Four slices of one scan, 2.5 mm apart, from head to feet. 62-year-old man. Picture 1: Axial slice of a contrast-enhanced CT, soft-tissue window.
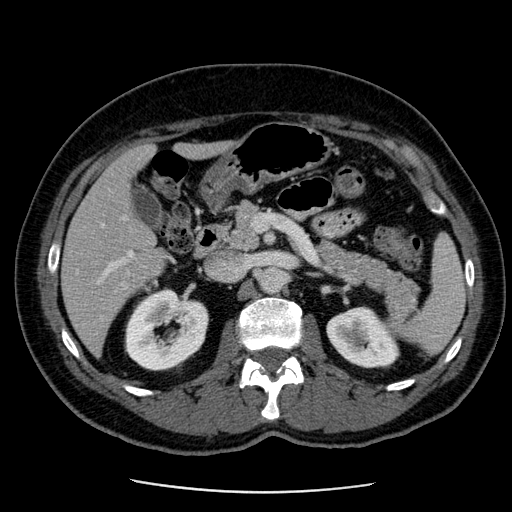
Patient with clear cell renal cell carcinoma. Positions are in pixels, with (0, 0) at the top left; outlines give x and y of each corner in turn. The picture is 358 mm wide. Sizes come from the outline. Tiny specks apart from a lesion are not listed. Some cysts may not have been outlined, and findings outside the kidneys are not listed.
[{"finding": "right kidney", "details": "65 × 52 mm", "outline": "<outline>162 290 171 290 179 296 201 301 208 313 205 339 200 348 182 363 167 369 150 370 138 365 125 351 125 328 133 310 145 297</outline>"}, {"finding": "left kidney", "details": "55 × 40 mm", "outline": "<outline>358 307 368 308 378 315 395 339 398 355 393 364 387 366 364 367 351 363 330 342 326 330 327 323 332 317</outline>"}]
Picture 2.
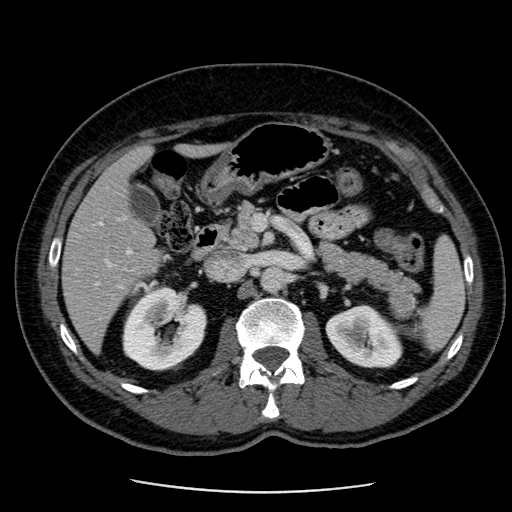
[{"finding": "right kidney", "details": "64 × 54 mm", "outline": "<outline>166 286 187 295 189 303 204 308 206 315 205 332 200 345 187 358 170 368 153 370 140 366 125 355 122 345 123 327 139 298</outline>"}, {"finding": "left kidney", "details": "57 mm in long axis", "outline": "<outline>357 306 368 306 378 311 399 339 401 353 399 359 387 367 366 367 350 362 327 336 326 324 330 317</outline>"}]
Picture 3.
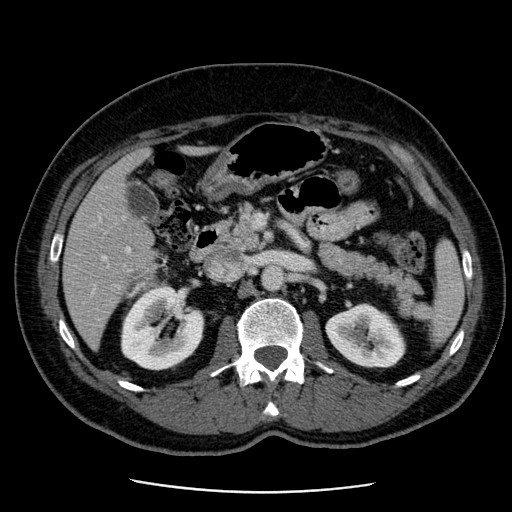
[{"finding": "right kidney", "details": "64 × 55 mm", "outline": "<outline>167 285 186 294 187 305 202 310 204 317 203 337 192 354 178 364 158 370 138 366 122 353 122 324 139 296 151 288</outline>"}, {"finding": "left kidney", "details": "58 × 42 mm", "outline": "<outline>357 305 369 305 384 312 396 325 404 342 403 354 395 365 388 367 367 367 353 363 331 344 325 329 331 316</outline>"}]
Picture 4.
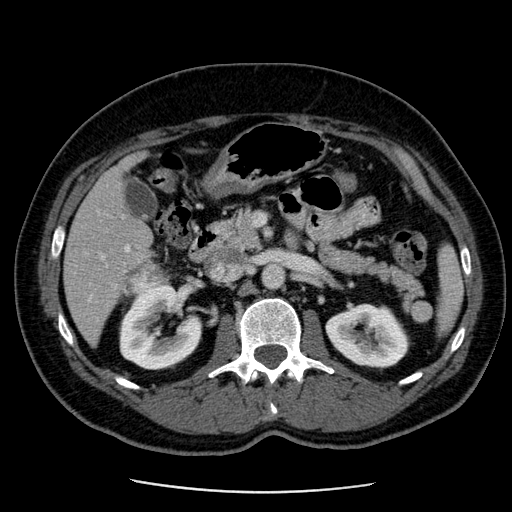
[{"finding": "outer part of the mass in the right kidney", "details": "34 mm in long axis", "outline": "<outline>147 260 157 261 164 265 170 275 170 280 158 287 154 293 148 295 133 295 125 291 123 284 124 276 134 266</outline>"}, {"finding": "right kidney", "details": "62 mm in long axis", "outline": "<outline>167 283 187 297 182 308 184 314 187 314 186 308 190 306 200 317 201 337 195 350 178 363 159 369 146 369 122 357 119 348 120 326 134 296 151 294</outline>"}, {"finding": "left kidney", "details": "61 × 44 mm", "outline": "<outline>361 304 384 306 393 312 407 334 408 349 396 364 390 366 356 364 330 341 326 332 327 321 331 316</outline>"}]